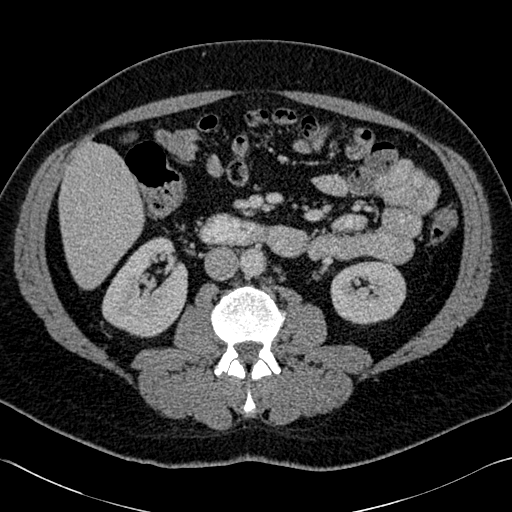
Picture 1: Contrast-enhanced CT, axial slice, soft-tissue window (W 350, L 50).
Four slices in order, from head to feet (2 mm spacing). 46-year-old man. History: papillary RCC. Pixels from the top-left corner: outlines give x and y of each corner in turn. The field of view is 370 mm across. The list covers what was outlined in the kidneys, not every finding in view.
The picture shows the right kidney, 74 mm in long axis, mean 95 HU; <outline>164 238 171 242 178 261 184 264 187 271 186 297 179 313 166 329 154 335 141 336 107 321 102 309 103 302 112 279 130 255 148 241</outline>. Left kidney: 55 × 45 mm, about 90 HU; <outline>364 262 390 264 399 271 405 283 405 297 399 309 386 319 366 324 340 317 331 297 331 284 334 276 342 270</outline>.
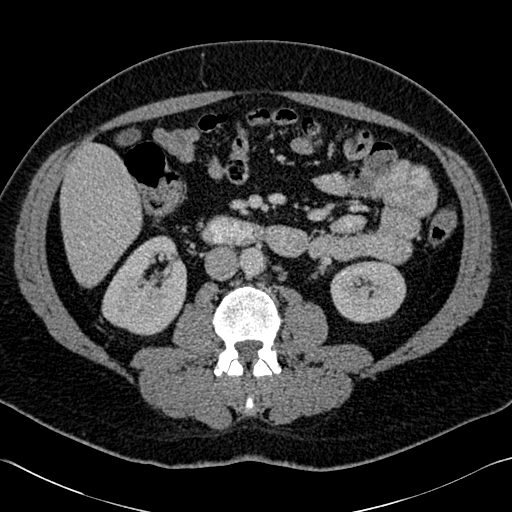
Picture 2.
The right kidney is seen (74 × 53 mm, mean 95 HU); <outline>166 237 173 242 177 257 186 269 186 291 179 311 163 330 153 334 135 333 113 324 104 316 102 309 104 296 112 278 141 244 150 239</outline>. The picture shows the left kidney, 55 × 45 mm, about 90 HU; <outline>357 263 386 263 394 267 403 277 405 296 399 308 389 317 367 323 355 322 342 316 333 302 331 283 335 274</outline>.
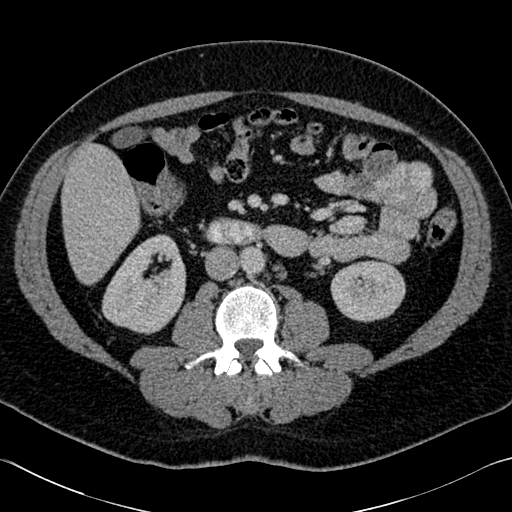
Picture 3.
The picture shows the right kidney, 75 mm in long axis, averaging 100 HU; <outline>162 235 171 238 179 251 186 276 183 299 173 317 159 330 148 333 117 325 107 319 102 309 104 295 127 257 150 238</outline>. Left kidney: 54 × 45 mm, averaging 90 HU; <outline>366 260 393 266 402 276 405 292 400 305 388 316 372 321 359 321 340 312 331 291 332 279 339 270</outline>.
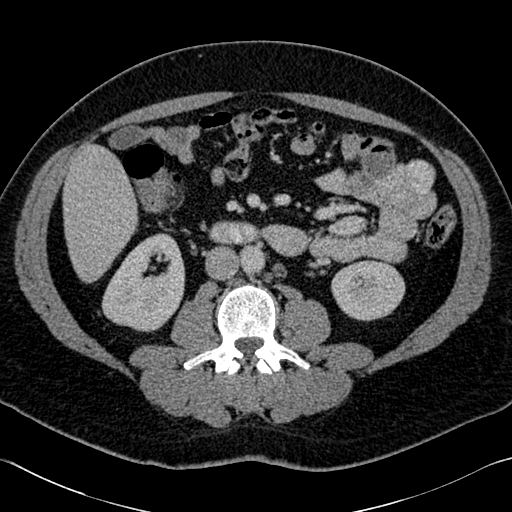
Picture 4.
Right kidney: 74 × 52 mm, averaging 100 HU; <outline>159 233 168 235 179 248 184 268 184 287 179 304 163 325 153 330 139 330 108 318 102 305 103 297 123 260 145 239</outline>. Left kidney: 54 × 44 mm, mean 95 HU; <outline>363 260 375 260 391 266 402 277 405 287 401 300 391 312 371 320 356 319 341 310 331 286 336 273</outline>.